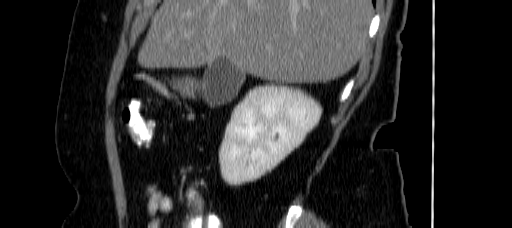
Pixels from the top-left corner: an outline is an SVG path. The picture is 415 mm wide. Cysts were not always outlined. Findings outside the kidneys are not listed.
Right kidney: 100 × 61 mm; outline M266 83H277L300 89L318 102L321 112L316 126L308 132L302 144L271 171L243 184H228L224 181L220 172L218 151L233 108L249 90Z.
Contrast-enhanced CT (delayed phase), sagittal reformat, soft-tissue window.